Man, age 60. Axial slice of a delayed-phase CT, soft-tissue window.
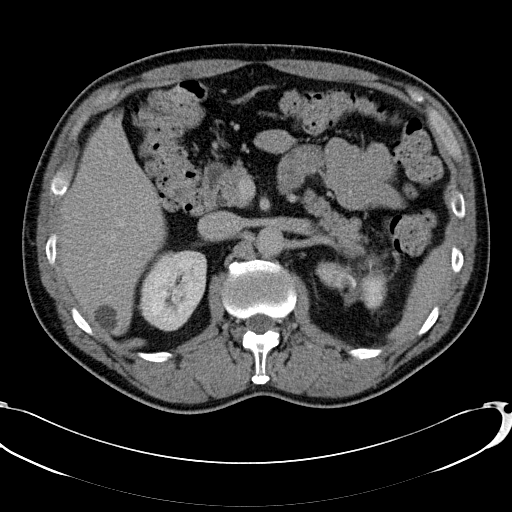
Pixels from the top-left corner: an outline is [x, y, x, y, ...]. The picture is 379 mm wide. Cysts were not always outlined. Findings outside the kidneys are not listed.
[{"finding": "right kidney", "details": "66 mm in long axis", "outline": "[188, 249, 199, 251, 205, 255, 207, 263, 204, 293, 194, 311, 183, 325, 174, 330, 163, 330, 149, 324, 142, 315, 139, 304, 141, 285, 152, 263, 165, 251]"}, {"finding": "outer part of the region outlined as a mass in the upper pole of the left kidney", "outline": "[319, 266, 329, 266, 335, 268, 334, 276, 330, 278, 328, 276, 323, 279, 318, 272]"}, {"finding": "left kidney", "outline": "[368, 256, 374, 256, 377, 265, 387, 277, 384, 301, 376, 310, 371, 310, 347, 288, 339, 290, 325, 285, 316, 274, 318, 263, 327, 261, 350, 265, 361, 275, 367, 272, 360, 269, 360, 265]"}]